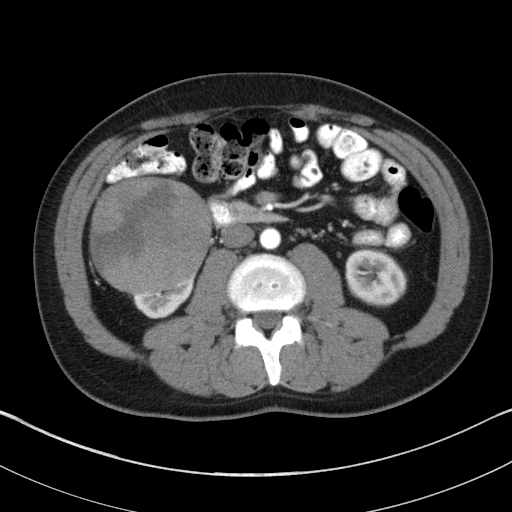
Picture 1: Contrast-enhanced CT (arterial phase), axial slice, soft-tissue window (W 400, L 50).
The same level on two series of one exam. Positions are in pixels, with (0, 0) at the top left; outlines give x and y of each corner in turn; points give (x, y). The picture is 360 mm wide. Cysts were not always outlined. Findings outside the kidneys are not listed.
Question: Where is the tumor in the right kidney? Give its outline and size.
Answer: <outline>144 177 170 178 186 184 204 199 211 222 211 241 195 274 175 288 131 294 112 286 97 270 90 250 92 217 101 192 120 181</outline>, 90 × 85 mm, averaging 50 HU.
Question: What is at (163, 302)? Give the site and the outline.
Answer: Right kidney, mean 125 HU; <outline>194 276 189 298 170 315 150 318 133 302 132 296 172 290</outline>.
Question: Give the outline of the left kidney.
Answer: <outline>371 250 382 252 394 259 404 272 406 280 405 289 400 298 387 305 376 305 356 297 351 292 346 277 346 262 349 255 356 251</outline>, 46 mm in long axis.
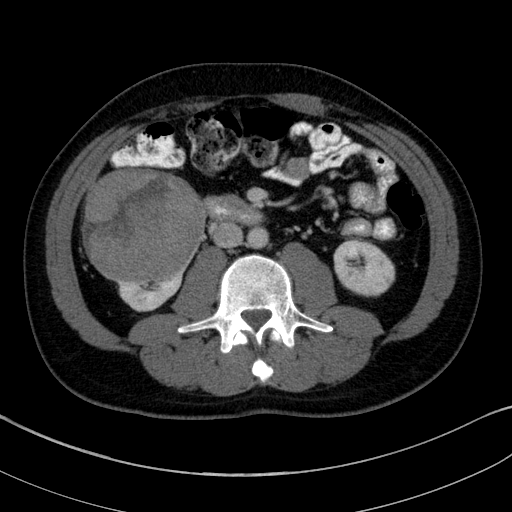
Picture 2: Axial slice of a venous-phase CT, soft-tissue window (W 450, L 110), mean of 3 thin slices.
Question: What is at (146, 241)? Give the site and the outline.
Answer: Tumor in the right kidney, 90 × 84 mm, about 75 HU; <outline>125 168 169 173 186 180 199 197 205 211 204 238 186 266 160 282 141 284 114 281 103 276 88 258 81 229 84 200 88 190 104 175</outline>.
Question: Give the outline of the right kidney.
Answer: <outline>189 262 177 291 153 310 134 310 119 297 115 282 137 285 161 283</outline>, about 165 HU.
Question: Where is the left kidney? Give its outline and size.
Answer: <outline>354 239 378 246 394 264 394 283 373 297 344 287 334 268 334 253 341 243</outline>, 48 × 36 mm, about 155 HU.
Mean attenuation of the tumor in the right kidney: 50 HU on picture 1 (arterial phase) and 75 HU on picture 2 (venous phase).
The tumor in the right kidney proved to be chromophobe renal cell carcinoma.